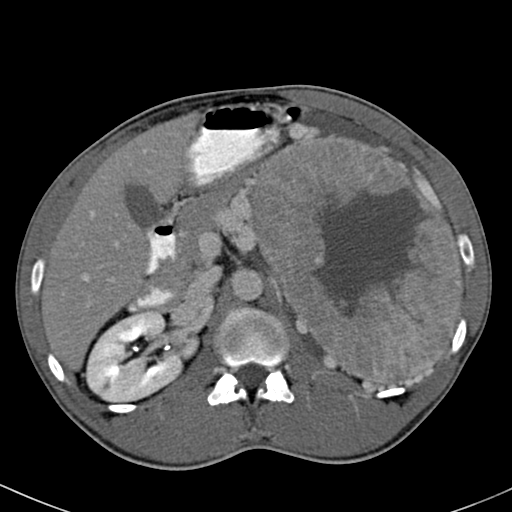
TECHNIQUE: Contrast-enhanced CT, axial slice, soft-tissue window.
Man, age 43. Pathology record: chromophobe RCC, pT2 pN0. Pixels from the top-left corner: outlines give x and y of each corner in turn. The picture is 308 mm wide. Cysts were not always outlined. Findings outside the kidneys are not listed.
FINDINGS:
1. The right kidney is seen (72 × 49 mm); <outline>152 310 162 314 168 328 175 329 187 338 196 336 197 348 191 358 184 361 181 374 147 397 133 402 107 402 92 393 87 385 86 365 93 345 101 333 128 315</outline>.
2. Region outlined for the mass in the left kidney: <outline>325 136 358 142 372 152 355 152 358 161 368 171 375 171 382 166 387 167 385 175 378 179 378 186 391 191 400 188 402 194 412 193 449 224 459 261 463 289 459 313 443 355 428 374 413 382 376 385 346 373 324 355 311 336 299 326 297 315 285 301 277 278 260 252 250 195 265 159 288 144 305 138</outline>.